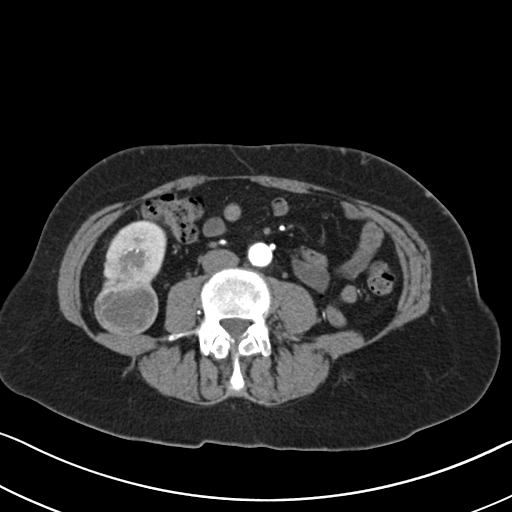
Picture 1: Axial slice of a contrast-enhanced CT (arterial phase), soft-tissue window (W 400, L 40).
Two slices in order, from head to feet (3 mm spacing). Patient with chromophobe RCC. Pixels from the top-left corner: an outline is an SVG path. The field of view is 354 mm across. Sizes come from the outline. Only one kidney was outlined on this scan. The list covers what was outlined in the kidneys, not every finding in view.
| Finding | Details | Position |
|---|---|---|
| Mass in the right kidney | 4.5 cm in long axis, mean 40 HU | outline M132 279L152 286L157 299V311L149 328L137 334L122 336L102 327L95 317L94 303L106 283Z |
| Right kidney | 5.6 × 4.2 cm | outline M147 220L163 228L166 237L165 252L162 265L151 285L132 278L104 283L103 272L107 248L120 228L133 221Z |
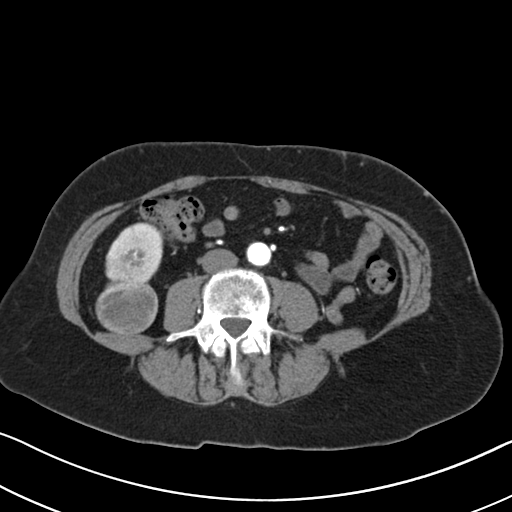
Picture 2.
| Finding | Details | Position |
|---|---|---|
| Mass in the right kidney | 4.4 × 3.9 cm, about 45 HU | outline M132 279L150 284L157 298V308L148 327L131 335L118 334L104 328L96 316L95 305L107 284Z |
| Right kidney | 5.1 × 3.6 cm, about 130 HU | outline M145 222L152 224L163 236V251L161 261L148 283L127 278L108 283L110 280L105 272V257L118 233L133 223Z |